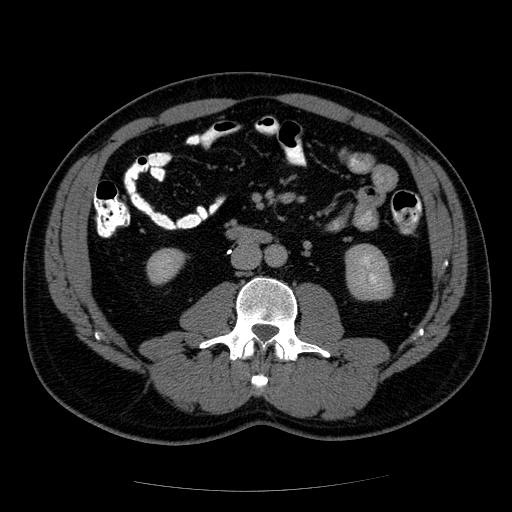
Axial slice of a delayed-phase CT, soft-tissue window.
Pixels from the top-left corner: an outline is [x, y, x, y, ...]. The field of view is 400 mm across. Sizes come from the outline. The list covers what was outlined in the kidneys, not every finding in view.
| Finding | Details | Position |
|---|---|---|
| Right kidney | 37 × 26 mm | outline [162, 248, 174, 248, 187, 254, 185, 262, 177, 275, 162, 285, 151, 284, 145, 269, 147, 260, 154, 252] |
| Left kidney | 51 × 39 mm | outline [365, 243, 376, 247, 384, 255, 394, 285, 391, 298, 361, 300, 351, 296, 345, 275, 345, 253, 349, 248] |